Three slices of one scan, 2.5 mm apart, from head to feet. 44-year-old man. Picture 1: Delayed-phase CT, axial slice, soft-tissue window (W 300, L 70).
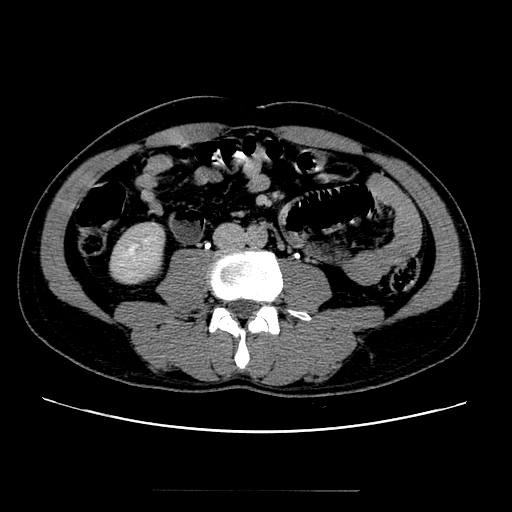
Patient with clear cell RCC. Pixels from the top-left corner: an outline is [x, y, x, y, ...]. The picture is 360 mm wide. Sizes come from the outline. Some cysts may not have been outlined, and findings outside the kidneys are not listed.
The right kidney is seen (51 × 35 mm, mean 120 HU); outline [143, 222, 162, 225, 165, 237, 162, 262, 150, 273, 150, 278, 137, 284, 115, 281, 110, 275, 109, 262, 113, 247, 124, 231]. The picture shows the edge of the tumor in the lower pole of the right kidney, 12 mm in long axis; outline [161, 264, 161, 272, 156, 276, 151, 277, 150, 274].
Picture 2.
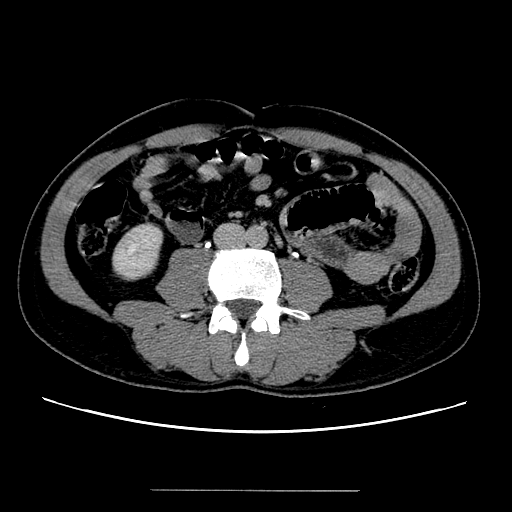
The right kidney is seen (47 × 33 mm, about 120 HU); outline [156, 224, 161, 229, 163, 238, 155, 269, 135, 281, 125, 281, 116, 276, 112, 269, 112, 255, 119, 239, 136, 225].
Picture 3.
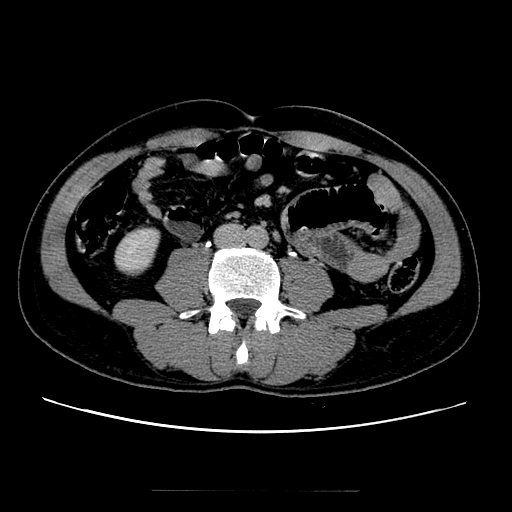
The picture shows the right kidney, 40 × 28 mm, about 120 HU; outline [135, 228, 156, 228, 160, 237, 150, 266, 136, 275, 128, 275, 118, 271, 114, 255, 120, 240].